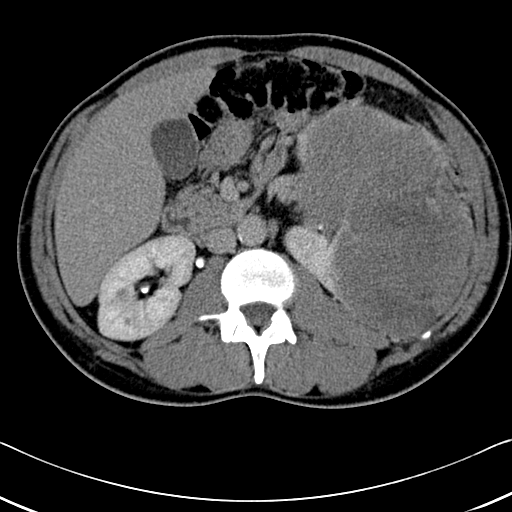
Picture 1: Axial slice of a contrast-enhanced CT (delayed phase), soft-tissue window (W 300, L 70).
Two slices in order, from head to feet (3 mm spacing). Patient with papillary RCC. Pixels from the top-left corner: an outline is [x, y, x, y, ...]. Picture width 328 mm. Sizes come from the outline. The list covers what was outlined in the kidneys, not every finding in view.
FINDINGS:
1. The right kidney is seen (8.3 × 5.2 cm, about 125 HU); outline [181, 235, 190, 239, 194, 247, 191, 277, 180, 288, 182, 296, 175, 314, 155, 333, 138, 340, 113, 340, 101, 334, 97, 325, 98, 293, 112, 263, 132, 249, 158, 236].
2. Left kidney: 4.5 × 2.5 cm, averaging 120 HU; outline [301, 225, 312, 231, 319, 229, 326, 236, 329, 248, 327, 287, 288, 252, 284, 240, 290, 227].
3. The picture shows a mass in the left kidney, 16.0 cm in long axis, about 50 HU; outline [356, 99, 389, 113, 401, 122, 417, 123, 431, 131, 450, 153, 451, 169, 449, 173, 462, 198, 470, 207, 474, 237, 463, 286, 452, 307, 439, 317, 431, 327, 421, 332, 410, 341, 394, 341, 381, 332, 365, 327, 332, 294, 328, 287, 329, 240, 321, 229, 312, 230, 302, 225, 302, 213, 298, 210, 293, 198, 293, 188, 301, 166, 297, 156, 297, 145, 301, 133, 321, 113, 335, 108, 341, 102].
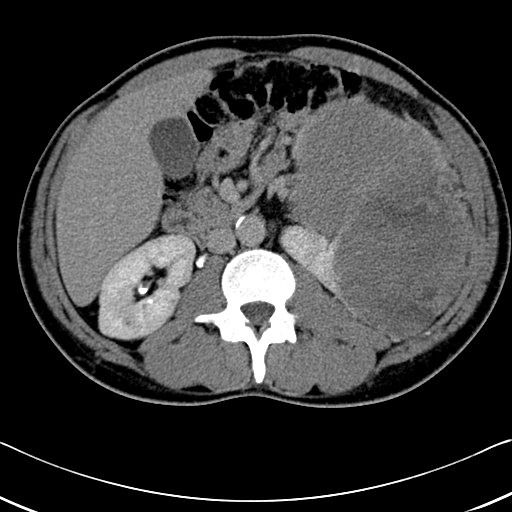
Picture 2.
FINDINGS:
1. The picture shows the right kidney, 8.3 × 5.0 cm, averaging 130 HU; outline [179, 234, 190, 238, 196, 251, 191, 278, 180, 288, 177, 306, 169, 319, 152, 333, 133, 340, 120, 340, 103, 335, 98, 327, 98, 296, 103, 279, 113, 264, 131, 250, 157, 236].
2. Left kidney: 4.5 × 2.4 cm, about 120 HU; outline [299, 225, 328, 240, 329, 262, 326, 285, 286, 251, 281, 241, 284, 229].
3. Mass in the left kidney: 16.2 × 10.6 cm, mean 50 HU; outline [363, 96, 401, 118, 415, 120, 430, 131, 444, 147, 448, 160, 448, 175, 459, 188, 460, 196, 470, 212, 473, 234, 467, 249, 464, 279, 457, 295, 435, 318, 430, 327, 422, 333, 405, 340, 394, 341, 383, 332, 368, 326, 351, 315, 327, 286, 330, 262, 328, 240, 320, 234, 305, 230, 291, 217, 289, 195, 296, 171, 293, 148, 297, 132, 311, 113, 335, 98].